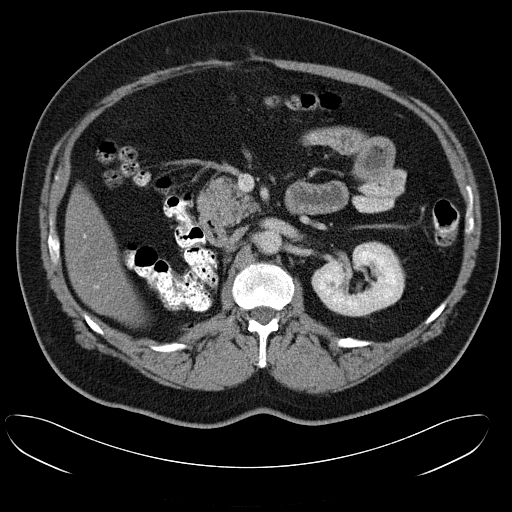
Venous-phase CT, axial slice, soft-tissue window.
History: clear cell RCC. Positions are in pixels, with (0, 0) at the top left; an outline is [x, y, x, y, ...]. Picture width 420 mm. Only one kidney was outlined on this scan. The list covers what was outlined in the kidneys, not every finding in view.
- Left kidney: 78 × 60 mm; outline [377, 241, 389, 246, 397, 255, 405, 275, 399, 300, 359, 316, 340, 314, 328, 309, 312, 285, 315, 270, 331, 258, 343, 253, 351, 261, 354, 249, 361, 243]